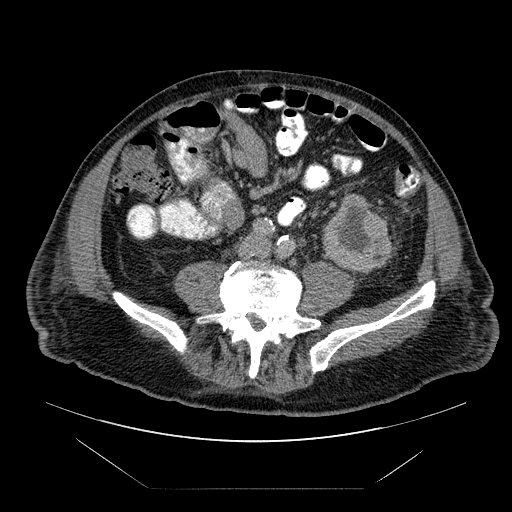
Picture 1: Axial slice of a contrast-enhanced CT, soft-tissue window.
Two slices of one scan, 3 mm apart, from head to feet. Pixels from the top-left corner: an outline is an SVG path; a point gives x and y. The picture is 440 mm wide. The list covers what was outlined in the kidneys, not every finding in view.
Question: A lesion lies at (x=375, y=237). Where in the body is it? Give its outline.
Answer: Left renal cyst, 70 × 58 mm; outline M348 194L364 196L369 209L387 221V235L392 244L391 257L385 266L365 273L339 267L327 257L323 247V226L338 210L342 198Z.
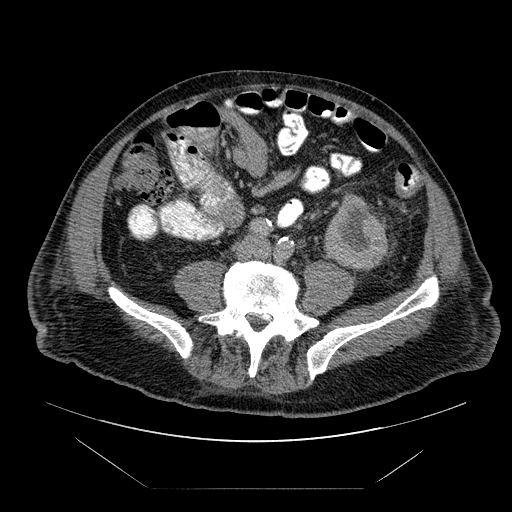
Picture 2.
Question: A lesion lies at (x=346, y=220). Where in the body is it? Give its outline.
Answer: Left renal cyst, 68 × 55 mm; outline M347 194L363 197L369 211L385 225L387 254L381 264L369 270L340 265L327 257L324 248L328 224Z.